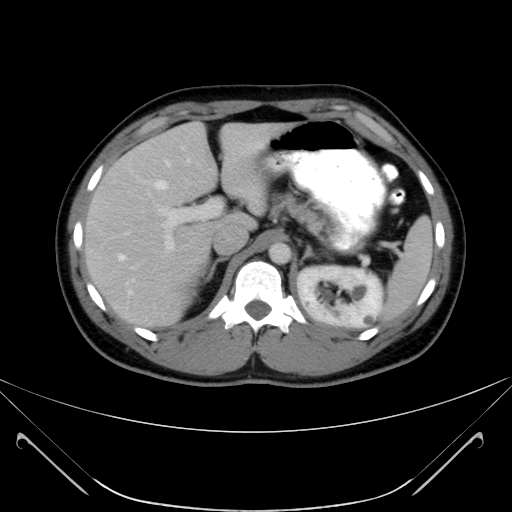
TECHNIQUE: Contrast-enhanced CT (venous phase), axial slice, soft-tissue window (W 360, L 60).
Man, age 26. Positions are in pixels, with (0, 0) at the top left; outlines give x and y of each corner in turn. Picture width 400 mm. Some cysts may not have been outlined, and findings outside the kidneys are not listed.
FINDINGS: The picture shows the left kidney, 7.1 × 5.3 cm; <outline>335 264 370 270 381 279 383 287 382 307 376 321 372 315 366 314 362 322 369 326 353 328 311 319 303 310 298 295 297 277 301 268 310 265</outline>.